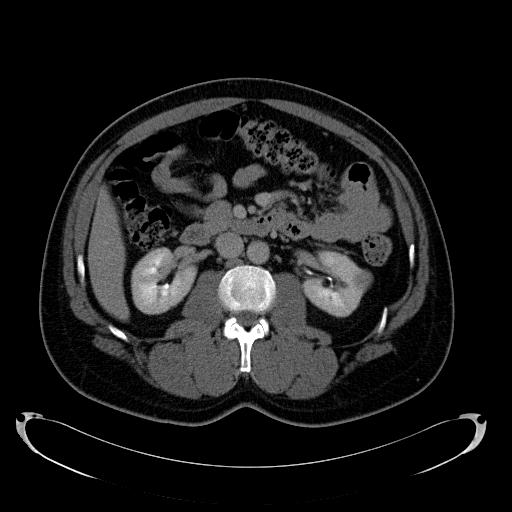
Picture 1: Contrast-enhanced CT, axial slice, soft-tissue window.
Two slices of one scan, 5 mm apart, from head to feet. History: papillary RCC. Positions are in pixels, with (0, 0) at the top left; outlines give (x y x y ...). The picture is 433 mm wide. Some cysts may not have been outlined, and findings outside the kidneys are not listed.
The picture shows the right kidney, 6.3 × 5.0 cm; outline (168 247 196 263 197 273 189 292 175 307 160 314 145 314 136 308 132 299 131 271 151 249). Left kidney: 6.2 × 5.3 cm; outline (320 249 347 255 360 268 353 272 349 284 364 293 356 309 346 317 335 317 319 309 302 291 305 273). Left renal mass: 2.1 × 1.9 cm; outline (361 269 369 271 372 275 372 282 370 286 365 291 355 289 351 286 350 283 350 279 353 273).
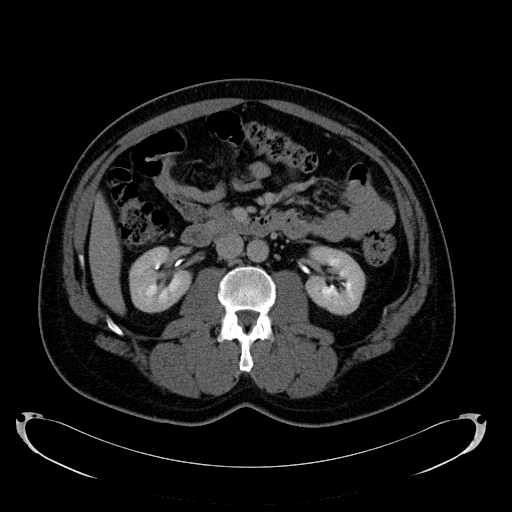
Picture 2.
Right kidney: 6.0 cm in long axis; outline (165 246 176 249 188 263 187 268 192 272 192 281 186 293 168 309 145 312 137 309 131 300 130 267 145 251). The left kidney is seen (6.6 × 5.0 cm); outline (321 245 340 249 351 255 364 272 365 284 361 301 349 314 343 316 331 313 318 306 306 293 304 285 309 267 308 251 310 247).